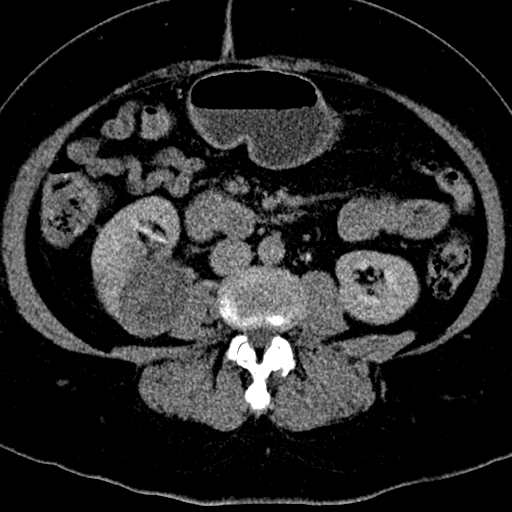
Picture 1: Axial slice of a delayed-phase CT, soft-tissue window (W 300, L 70).
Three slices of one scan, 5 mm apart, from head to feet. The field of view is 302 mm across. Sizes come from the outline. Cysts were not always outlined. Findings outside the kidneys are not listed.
| Finding | Details |
|---|---|
| Right kidney | – |
| Mass in the right kidney | 5.4 × 4.5 cm |
| Left kidney | 5.3 × 4.4 cm |
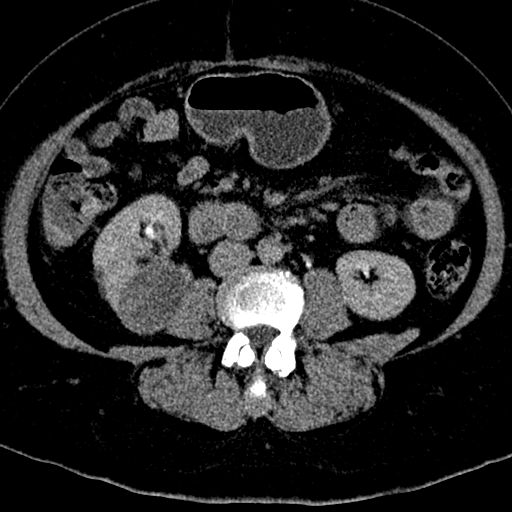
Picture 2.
| Finding | Details |
|---|---|
| Right kidney | – |
| Mass in the right kidney | 5.0 × 3.7 cm |
| Left kidney | 5.0 × 4.1 cm |
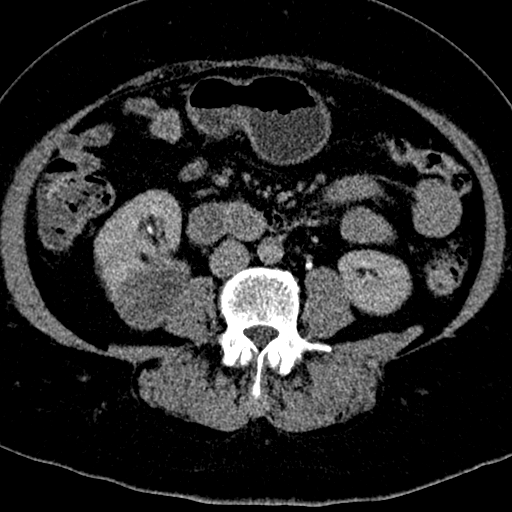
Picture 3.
| Finding | Details |
|---|---|
| Right kidney | – |
| Mass in the right kidney | 4.7 cm in long axis |
| Left kidney | 4.7 × 3.7 cm |
Pathology of the mass in the right kidney: clear cell RCC.